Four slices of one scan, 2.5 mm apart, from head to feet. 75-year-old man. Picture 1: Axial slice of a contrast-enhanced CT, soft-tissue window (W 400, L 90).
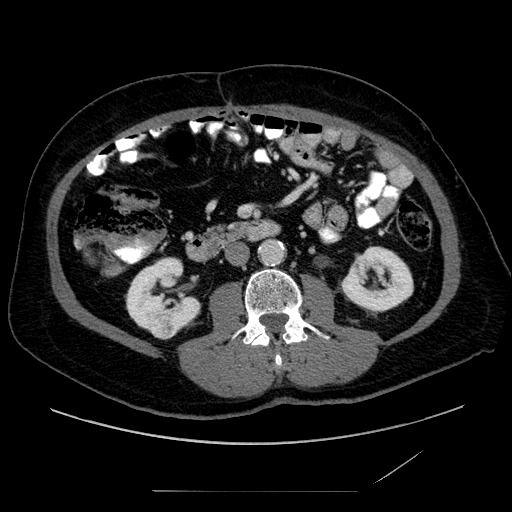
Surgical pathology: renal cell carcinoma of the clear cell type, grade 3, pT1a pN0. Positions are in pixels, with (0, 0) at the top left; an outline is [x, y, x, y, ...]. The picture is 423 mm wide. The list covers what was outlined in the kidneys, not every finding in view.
[{"finding": "mass in the middle part of the right kidney", "details": "23 × 22 mm, averaging 155 HU", "outline": "[162, 313, 170, 314, 174, 323, 174, 333, 171, 338, 167, 339, 161, 339, 155, 337, 149, 328, 150, 320, 156, 315]"}, {"finding": "right kidney", "outline": "[166, 257, 182, 261, 182, 275, 177, 285, 190, 283, 191, 290, 186, 295, 194, 296, 201, 305, 198, 315, 173, 335, 175, 323, 170, 314, 161, 312, 153, 317, 148, 323, 149, 331, 131, 318, 125, 299, 138, 271]"}, {"finding": "left kidney", "details": "60 × 54 mm", "outline": "[377, 246, 395, 252, 408, 266, 413, 282, 412, 293, 407, 300, 380, 311, 366, 309, 353, 303, 341, 285, 352, 262, 368, 248]"}]
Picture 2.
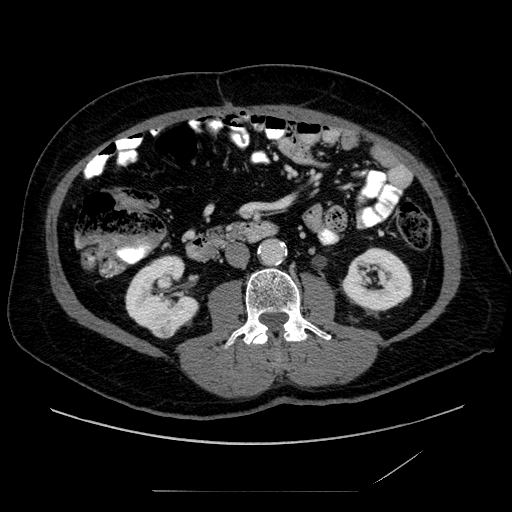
[{"finding": "right kidney", "details": "65 × 60 mm", "outline": "[163, 256, 176, 256, 182, 259, 184, 268, 180, 280, 173, 283, 179, 285, 187, 281, 190, 283, 189, 294, 198, 302, 198, 310, 175, 331, 170, 315, 163, 313, 153, 318, 149, 329, 143, 327, 125, 308, 125, 295, 130, 282, 137, 271]"}, {"finding": "mass in the middle part of the right kidney", "details": "22 × 21 mm, about 155 HU", "outline": "[163, 313, 170, 315, 174, 326, 174, 332, 172, 336, 168, 338, 161, 338, 155, 336, 150, 329, 150, 323, 153, 318]"}, {"finding": "left kidney", "details": "59 × 52 mm", "outline": "[372, 248, 383, 249, 398, 256, 407, 266, 411, 279, 409, 297, 385, 310, 360, 306, 350, 300, 342, 286, 350, 262]"}]
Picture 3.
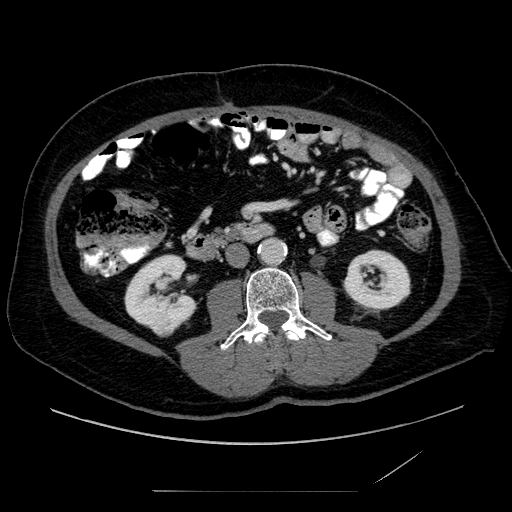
[{"finding": "right kidney", "details": "65 × 59 mm", "outline": "[166, 254, 179, 256, 185, 264, 180, 281, 189, 283, 185, 292, 195, 301, 195, 311, 189, 319, 175, 329, 172, 320, 164, 314, 153, 320, 151, 329, 136, 322, 128, 314, 124, 302, 126, 289, 134, 273, 157, 257]"}, {"finding": "mass in the middle part of the right kidney", "details": "20 mm in long axis, mean 150 HU", "outline": "[163, 315, 167, 316, 172, 320, 174, 328, 172, 334, 166, 337, 159, 337, 153, 332, 152, 328, 153, 321, 158, 316]"}, {"finding": "left kidney", "details": "56 × 49 mm", "outline": "[371, 250, 389, 252, 405, 264, 408, 271, 410, 290, 408, 296, 387, 309, 379, 310, 360, 305, 350, 298, 343, 286, 350, 262, 360, 254]"}]
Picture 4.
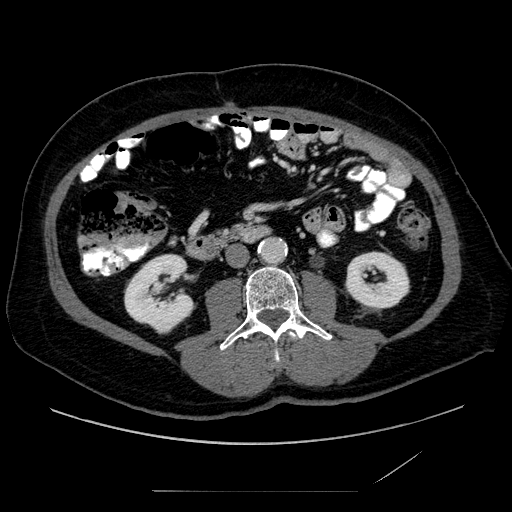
[{"finding": "right kidney", "details": "66 mm in long axis", "outline": "[163, 254, 176, 254, 186, 262, 188, 280, 171, 284, 170, 289, 161, 295, 166, 297, 179, 288, 184, 288, 191, 297, 193, 309, 189, 316, 172, 329, 169, 323, 162, 319, 157, 322, 153, 329, 130, 316, 124, 305, 124, 290, 144, 263]"}, {"finding": "outer part of the mass in the middle part of the right kidney", "details": "14 × 11 mm", "outline": "[163, 320, 169, 323, 171, 330, 167, 333, 159, 333, 155, 328, 158, 321]"}, {"finding": "left kidney", "details": "55 mm in long axis, about 175 HU", "outline": "[368, 252, 387, 253, 405, 267, 408, 292, 398, 303, 379, 309, 360, 303, 350, 295, 345, 285, 350, 261]"}]